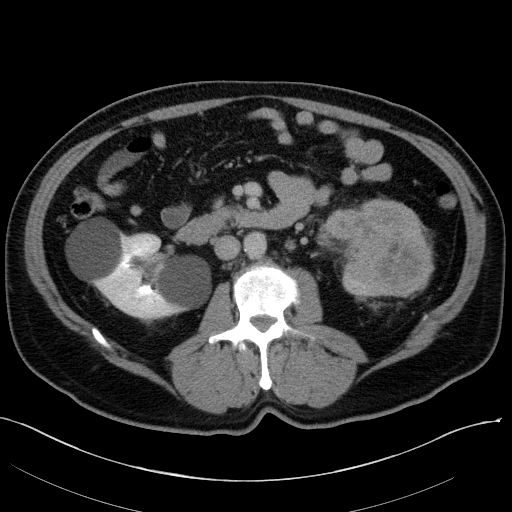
Picture 1: Axial slice of a contrast-enhanced CT (delayed phase), soft-tissue window (W 350, L 50).
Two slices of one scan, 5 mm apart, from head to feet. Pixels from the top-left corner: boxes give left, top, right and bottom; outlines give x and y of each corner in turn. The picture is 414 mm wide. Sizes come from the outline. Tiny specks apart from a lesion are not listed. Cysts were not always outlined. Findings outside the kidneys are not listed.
The picture shows a right renal cyst (no. 1), 54 × 46 mm, averaging −5 HU; <outline>101 217 120 231 121 262 109 275 89 282 71 269 66 246 78 224</outline>. The right kidney is seen; <outline>121 231 127 235 143 232 154 234 160 239 160 250 166 247 171 250 173 255 164 261 157 276 157 291 166 302 187 310 161 319 143 321 123 313 90 283 110 275 121 262</outline>. A right renal cyst (no. 2) is seen (47 × 46 mm, averaging 0 HU); <outline>174 255 196 256 209 267 211 291 207 300 198 307 186 309 163 300 158 291 157 282 163 264</outline>. The left kidney is seen (averaging 70 HU); <outline>342 276 344 279 371 297 355 298 343 287 341 280</outline>. Tumor in the left kidney: 98 mm in long axis, mean 55 HU; <outline>373 199 389 199 403 203 415 212 432 251 433 269 426 287 406 297 373 296 344 279 341 255 330 249 323 235 323 225 331 212 340 209 357 208 365 201</outline>.
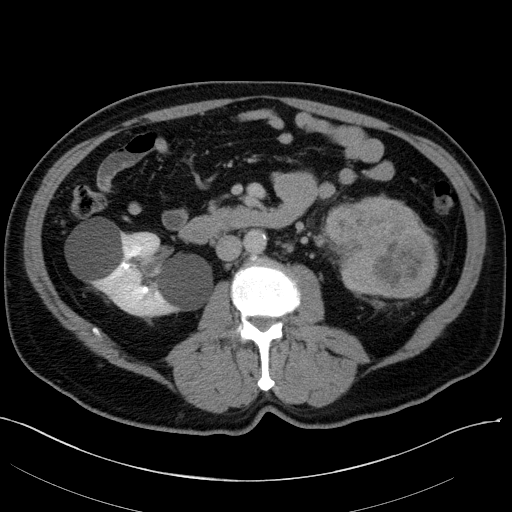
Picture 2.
Right renal cyst (no. 1): 54 × 48 mm, about −5 HU; <outline>100 217 120 230 123 257 109 275 87 282 72 273 65 246 78 224</outline>. The right kidney is seen; <outline>121 231 154 233 159 237 161 245 171 250 159 266 155 283 163 300 180 311 143 318 122 311 89 283 107 277 120 265 124 257</outline>. A right renal cyst (no. 2) is seen (48 × 45 mm, about 0 HU); <outline>177 253 197 255 211 268 211 294 208 300 196 309 181 310 163 300 156 281 161 264</outline>. The left kidney is seen; <box>345 286 356 292</box>. A tumor in the left kidney is seen (103 × 82 mm, averaging 50 HU); <outline>382 195 403 202 415 212 436 243 437 268 427 292 414 298 390 298 357 292 345 286 340 273 338 257 328 248 323 230 327 214 331 208 342 203 355 203 367 197</outline>.
Tissue diagnosis of the tumor in the left kidney: renal cell carcinoma of the clear cell type.